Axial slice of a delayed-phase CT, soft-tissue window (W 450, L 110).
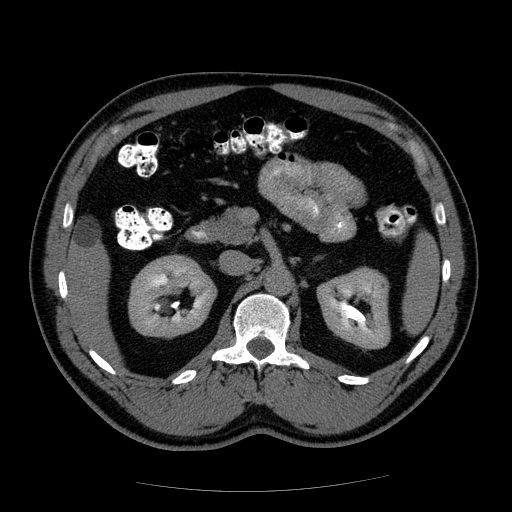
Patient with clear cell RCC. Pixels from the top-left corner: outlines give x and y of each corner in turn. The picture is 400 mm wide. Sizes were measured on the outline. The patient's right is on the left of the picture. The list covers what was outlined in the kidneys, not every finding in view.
FINDINGS:
1. The right kidney is seen (73 × 64 mm, about 130 HU); <outline>177 253 192 258 212 279 217 291 204 322 189 332 171 338 145 336 136 331 128 313 130 287 134 275 148 262 163 255</outline>.
2. The left kidney is seen (71 × 61 mm); <outline>361 266 377 270 385 276 389 284 389 343 384 347 366 350 334 335 325 323 317 297 317 286 328 279</outline>.